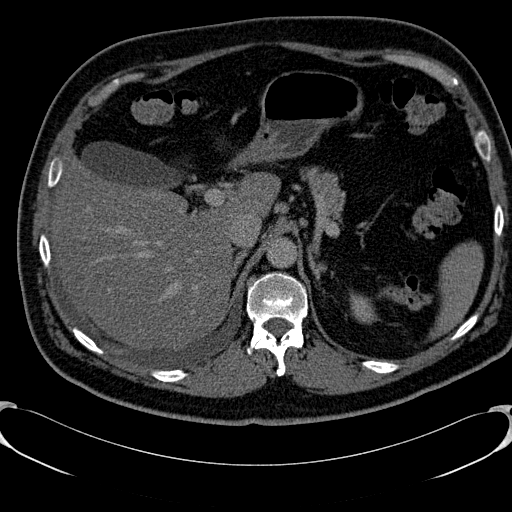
TECHNIQUE: Axial slice of a venous-phase CT, soft-tissue window (W 450, L 110).
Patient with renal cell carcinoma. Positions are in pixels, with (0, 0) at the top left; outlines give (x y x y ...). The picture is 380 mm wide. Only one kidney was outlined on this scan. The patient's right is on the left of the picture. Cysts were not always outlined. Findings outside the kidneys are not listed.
FINDINGS: Left kidney: 2.8 × 1.7 cm, mean 75 HU; outline (351 292 370 298 377 316 377 320 367 323 359 321 352 313 350 295).